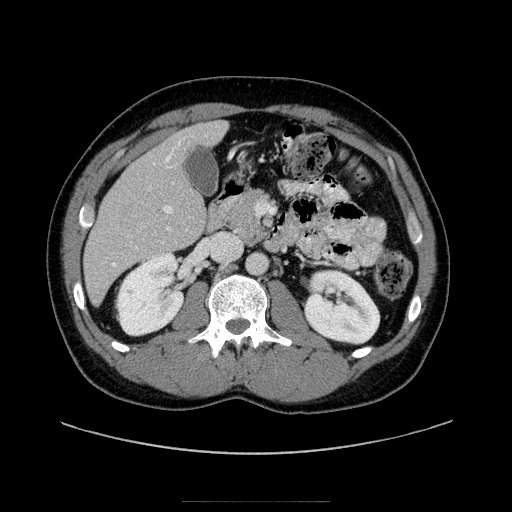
Picture 1: Contrast-enhanced CT, axial slice, soft-tissue window (W 360, L 60).
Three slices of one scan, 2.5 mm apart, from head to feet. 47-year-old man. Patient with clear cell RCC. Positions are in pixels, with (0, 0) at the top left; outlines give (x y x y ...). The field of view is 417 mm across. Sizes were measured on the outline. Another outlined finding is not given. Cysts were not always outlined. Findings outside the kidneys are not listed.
[{"finding": "right kidney", "details": "75 × 52 mm", "outline": "(172 254 178 262 176 274 183 296 180 308 172 320 157 331 136 336 123 331 115 307 123 279 136 266 153 257)"}, {"finding": "left kidney", "details": "70 × 53 mm", "outline": "(326 270 342 272 364 287 377 307 379 316 378 327 370 338 362 343 342 342 324 336 310 326 304 309 313 274)"}]
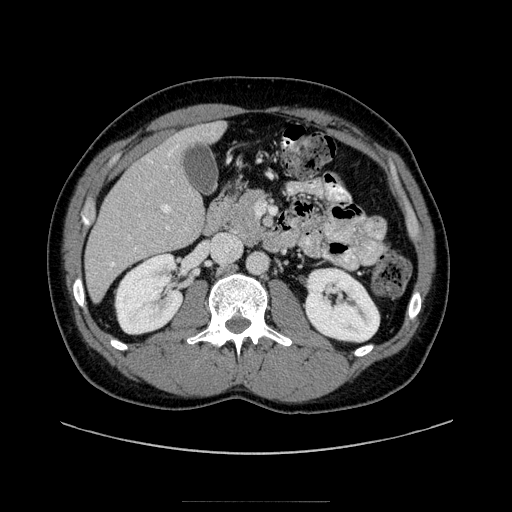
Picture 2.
[{"finding": "right kidney", "details": "74 × 52 mm", "outline": "(161 254 172 255 176 264 174 273 182 296 180 306 165 325 153 331 131 334 123 331 117 320 114 302 116 290 124 274 149 258)"}, {"finding": "left kidney", "details": "72 mm in long axis", "outline": "(336 268 350 274 365 287 379 316 378 328 369 339 361 342 339 340 321 333 311 324 305 303 308 295 307 280 311 271)"}]
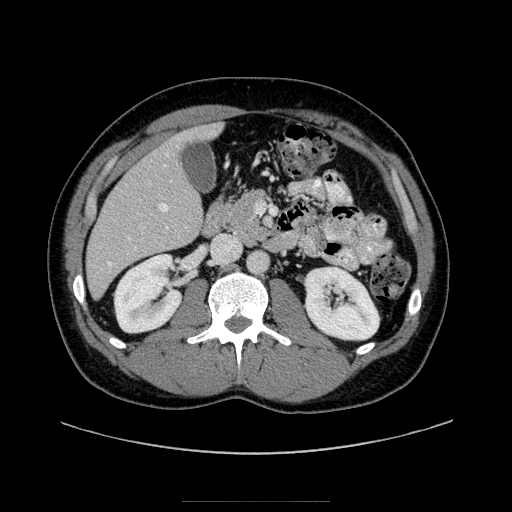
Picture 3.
[{"finding": "right kidney", "details": "73 × 52 mm", "outline": "(160 254 170 255 174 268 170 274 174 276 180 291 180 304 168 321 155 329 134 333 123 331 116 319 113 301 119 280 128 269 140 262)"}, {"finding": "left kidney", "details": "74 × 51 mm", "outline": "(336 267 362 283 378 311 377 331 365 340 345 340 318 329 310 320 305 306 307 294 304 283 310 270)"}]